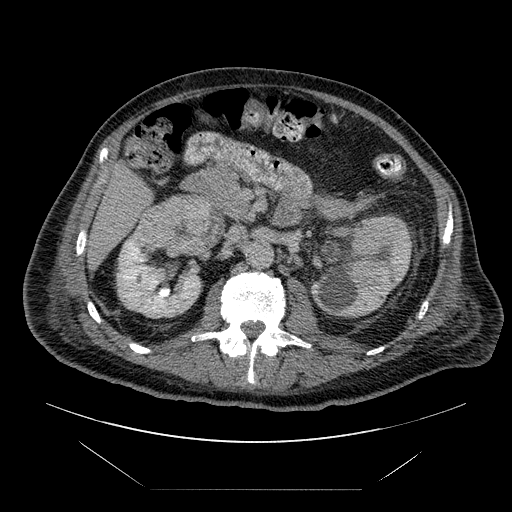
Picture 1: Contrast-enhanced CT, axial slice, soft-tissue window (W 360, L 60).
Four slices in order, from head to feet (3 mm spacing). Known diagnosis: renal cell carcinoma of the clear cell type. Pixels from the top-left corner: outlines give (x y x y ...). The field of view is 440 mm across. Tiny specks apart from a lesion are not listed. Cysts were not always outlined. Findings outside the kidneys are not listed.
FINDINGS:
1. The right kidney is seen (86 × 75 mm); outline (138 224 146 243 180 255 177 257 169 257 164 251 158 250 151 257 162 264 176 260 180 262 176 273 167 281 171 289 190 256 193 256 199 266 198 274 202 282 201 291 195 303 179 315 170 318 149 318 126 309 118 298 115 287 117 258 122 244).
2. A mass in the right kidney is seen (74 × 54 mm); outline (194 194 204 196 221 210 225 225 217 243 200 258 146 243 139 225 142 212 169 196).
3. Left kidney (part 1 of 2): outline (350 245 351 249 350 251 359 257 359 261 357 263 351 263 349 265 342 264 340 261 334 259 334 258 336 256 335 253 338 250 346 250 349 248).
4. Left kidney (part 2 of 2): outline (387 215 401 218 407 225 411 241 410 261 406 275 388 294 384 303 377 309 355 318 336 316 321 310 312 297 312 285 316 281 317 296 323 305 331 312 339 312 352 305 358 296 355 274 361 278 374 278 384 274 385 266 380 257 382 253 385 255 392 241 390 232 379 223 360 224 361 220).
5. The picture shows a left renal cyst or adjoining cysts, 86 × 38 mm; outline (370 223 387 228 391 241 385 255 382 252 379 257 385 266 384 274 374 277 360 277 354 274 357 295 353 303 339 311 326 308 318 296 319 279 333 266 360 262 359 257 351 251 351 229).
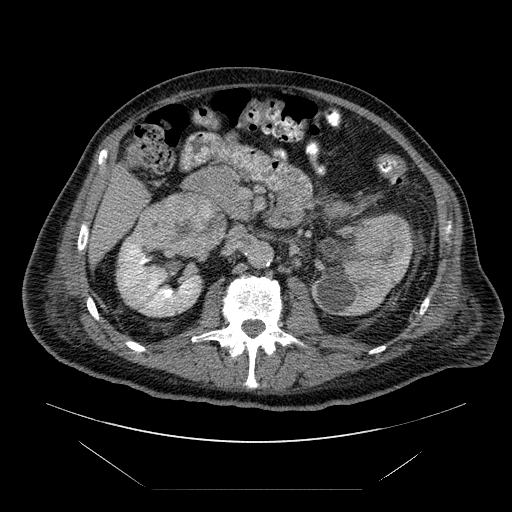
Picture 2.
FINDINGS:
1. The picture shows the right kidney, outline (137 224 144 243 158 250 152 253 157 258 155 263 169 259 160 251 169 251 183 264 168 282 171 286 177 286 176 279 181 276 185 264 190 261 200 261 195 264 202 278 202 290 188 310 174 316 148 317 125 305 120 298 114 274 121 243).
2. A mass in the right kidney is seen (76 mm in long axis); outline (175 193 200 194 224 213 225 233 220 243 204 259 182 257 170 250 155 249 144 243 138 224 141 211).
3. Left kidney (part 1 of 3): outline (317 280 316 298 325 311 319 307 312 297 312 285).
4. The left kidney (part 2 of 3) is seen; outline (393 214 401 216 408 223 413 247 407 270 380 305 370 311 352 316 330 313 343 312 352 305 357 296 357 285 363 280 385 279 395 237 389 222).
5. The picture shows the left kidney (part 3 of 3), outline (386 214 383 219 368 222 361 221 367 217).
6. The picture shows a left renal cyst or adjoining cysts, 101 mm in long axis; outline (387 214 392 214 389 222 394 237 388 255 387 277 380 281 363 279 356 285 356 296 352 305 343 311 326 311 317 298 316 286 323 273 340 263 333 251 351 244 352 227 361 222 383 220).
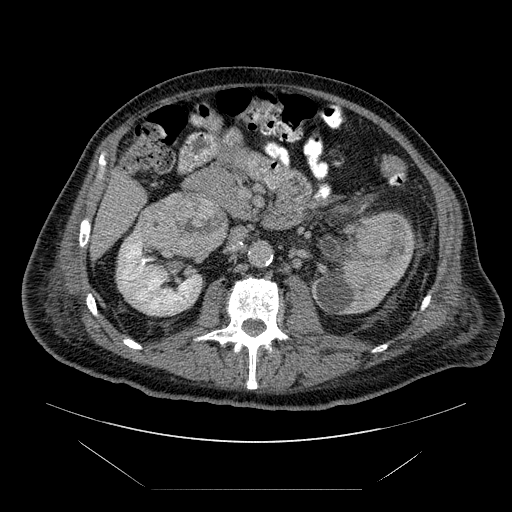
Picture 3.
FINDINGS:
1. Right kidney: 87 × 66 mm; outline (136 223 143 241 148 246 182 258 184 263 192 264 202 275 202 289 188 309 171 316 149 316 127 303 118 290 114 277 116 258 120 245).
2. The picture shows a mass in the right kidney, 79 mm in long axis; outline (177 191 194 192 213 200 225 211 228 228 222 244 198 262 148 246 141 237 137 223 141 210).
3. The picture shows the left kidney (part 1 of 3), outline (318 279 315 284 315 295 320 307 316 303 315 299 313 298 312 294 312 285 313 282).
4. The picture shows the left kidney (part 2 of 3), outline (381 212 378 215 371 217 366 222 359 222 362 216 371 216).
5. The left kidney (part 3 of 3) is seen; outline (403 216 406 217 413 233 414 248 403 275 374 308 358 313 338 314 353 302 360 285 387 279 393 269 393 251 400 220).
6. A left renal cyst or adjoining cysts is seen (106 × 50 mm); outline (387 211 394 211 402 216 399 220 399 230 395 235 392 251 392 269 387 279 376 283 370 282 359 285 355 290 353 302 343 311 329 313 324 311 316 296 316 284 319 278 337 266 337 263 333 260 331 254 334 247 344 243 352 236 349 226 360 222 366 223 371 217).
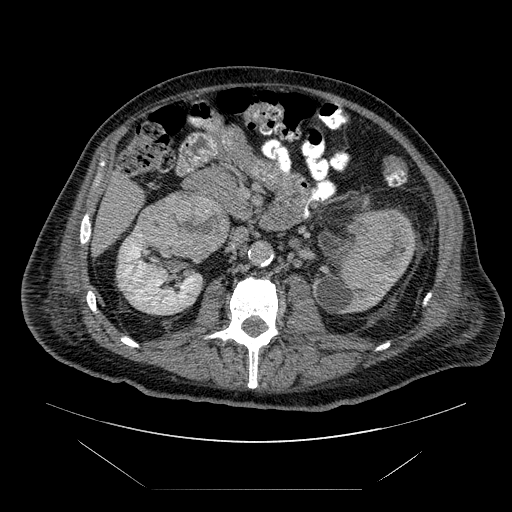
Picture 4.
FINDINGS:
1. The picture shows the right kidney, 86 × 68 mm; outline (136 223 145 243 155 250 167 252 181 258 182 262 198 263 194 264 192 268 202 275 202 288 194 303 188 308 169 315 148 314 131 305 119 291 115 280 116 259 120 244).
2. The picture shows a mass in the right kidney, 80 mm in long axis; outline (175 191 196 192 211 197 222 205 229 219 229 230 220 248 202 261 195 262 188 257 177 257 167 251 156 250 145 243 137 222 141 210).
3. The left kidney (part 1 of 3) is seen; outline (318 279 315 286 315 298 312 286 315 280).
4. Left kidney (part 2 of 3): outline (373 210 375 211 369 214 365 219 354 222 354 216 361 212).
5. Left kidney (part 3 of 3): outline (409 221 414 232 414 251 401 277 377 304 364 311 339 313 350 305 356 289 373 284 382 285 393 276 397 259 395 247 402 237 404 225).
6. The picture shows a left renal cyst or adjoining cysts, 108 × 53 mm; outline (392 208 401 211 408 218 408 222 404 225 401 237 394 247 396 259 393 275 382 284 374 283 356 289 350 304 345 309 332 313 326 311 316 298 316 285 319 278 334 272 336 267 330 253 336 244 350 236 348 229 349 225 365 220 370 214 379 210).